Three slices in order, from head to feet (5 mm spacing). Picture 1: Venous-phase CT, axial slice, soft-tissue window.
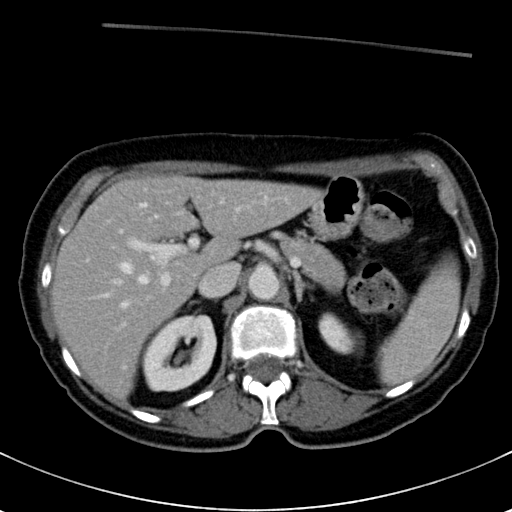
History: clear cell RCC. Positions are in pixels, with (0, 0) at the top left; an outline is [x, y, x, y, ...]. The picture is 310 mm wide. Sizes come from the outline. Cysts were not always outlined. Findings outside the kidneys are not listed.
The right kidney is seen (56 × 39 mm); outline [204, 315, 211, 319, 216, 348, 207, 373, 185, 388, 150, 389, 146, 383, 142, 360, 153, 336, 165, 324, 178, 317]. The left kidney is seen (29 × 17 mm); outline [331, 312, 346, 324, 353, 343, 351, 352, 348, 353, 337, 352, 328, 346, 323, 340, 318, 327, 319, 318, 323, 313].
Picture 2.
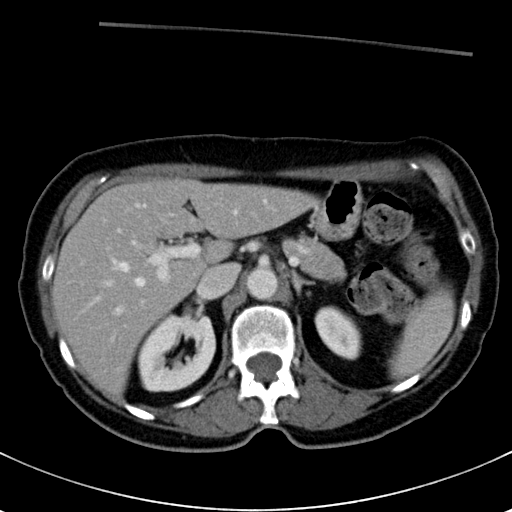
The picture shows the right kidney, 58 × 41 mm; outline [172, 315, 209, 317, 216, 346, 205, 372, 180, 389, 154, 392, 145, 389, 141, 383, 137, 359, 142, 343, 153, 328]. The picture shows the left kidney, 38 × 24 mm; outline [325, 306, 337, 307, 354, 319, 362, 338, 362, 349, 358, 358, 350, 359, 338, 356, 324, 344, 318, 335, 315, 323, 315, 316, 319, 308].
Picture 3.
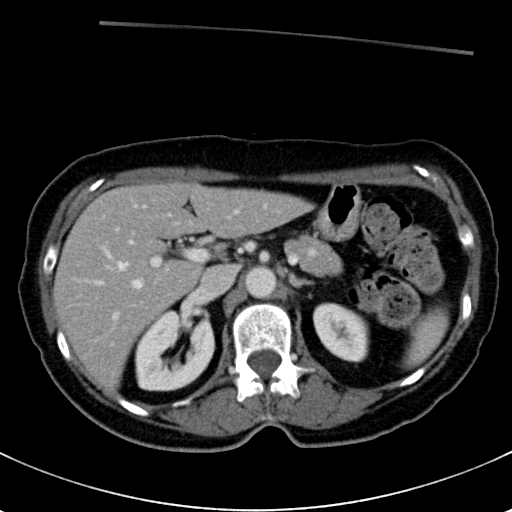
Right kidney: 58 × 42 mm; outline [169, 311, 191, 317, 195, 323, 207, 319, 211, 324, 214, 347, 211, 359, 192, 382, 171, 390, 140, 388, 136, 377, 135, 352, 141, 337, 152, 323]. Left kidney: 43 × 29 mm; outline [337, 303, 364, 318, 368, 328, 366, 357, 356, 362, 347, 361, 324, 346, 313, 325, 313, 313, 318, 305].